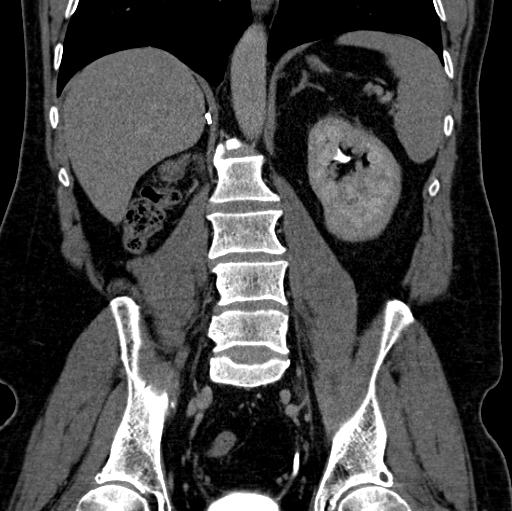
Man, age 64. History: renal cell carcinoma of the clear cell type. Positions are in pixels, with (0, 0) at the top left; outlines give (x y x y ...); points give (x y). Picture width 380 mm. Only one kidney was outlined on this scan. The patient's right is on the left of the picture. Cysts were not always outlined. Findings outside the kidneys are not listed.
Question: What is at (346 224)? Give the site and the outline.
Answer: Left kidney, 98 × 66 mm, about 110 HU; outline (328 114 341 116 370 132 385 144 400 168 397 203 384 228 374 237 350 240 329 232 322 206 309 182 309 129).
Delayed-phase CT, coronal reformat, soft-tissue window (W 450, L 110).